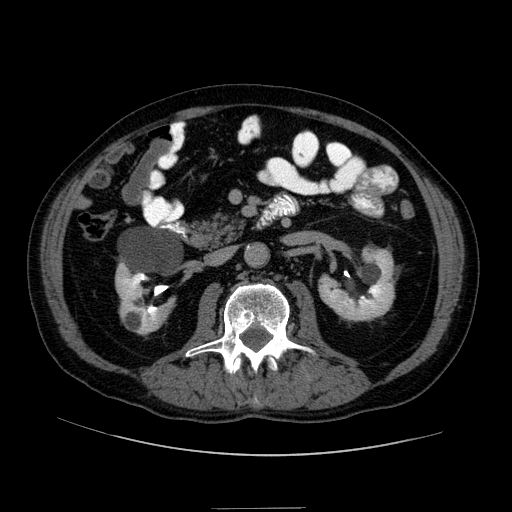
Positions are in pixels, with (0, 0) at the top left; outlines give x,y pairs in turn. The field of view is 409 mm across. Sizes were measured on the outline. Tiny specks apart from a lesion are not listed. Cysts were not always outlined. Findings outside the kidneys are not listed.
FINDINGS:
1. The picture shows a right renal cyst (no. 1), 1.6 × 1.4 cm, mean 15 HU; outline (129,312,135,312,141,315,141,324,139,328,135,330,128,329,125,324,125,316).
2. Right kidney: outline (118,258,131,272,146,273,155,284,171,285,153,302,158,306,172,295,176,297,175,307,158,330,145,335,132,331,139,328,142,315,135,311,129,312,124,316,125,324,130,330,121,322,115,286).
3. A right renal cyst (no. 2) is seen (5.4 cm in long axis, averaging 15 HU); outline (142,226,175,232,180,237,182,246,179,268,167,275,154,271,131,272,118,257,119,236,130,228).
4. The left kidney is seen; outline (367,244,390,249,396,269,394,299,391,309,386,314,370,321,347,321,341,319,320,299,317,281,323,272,329,272,331,263,336,262,336,267,330,276,341,283,342,287,345,287,343,271,345,269,357,289,361,291,369,285,376,284,381,276,380,269,374,261,361,263,361,279,347,256,352,256,357,262,361,249).
5. A left renal cyst is seen (1.9 cm in long axis, averaging 15 HU); outline (374,262,380,269,380,275,376,284,369,284,364,283,361,278,361,267,366,263).
Axial slice of a contrast-enhanced CT, soft-tissue window (W 450, L 110).